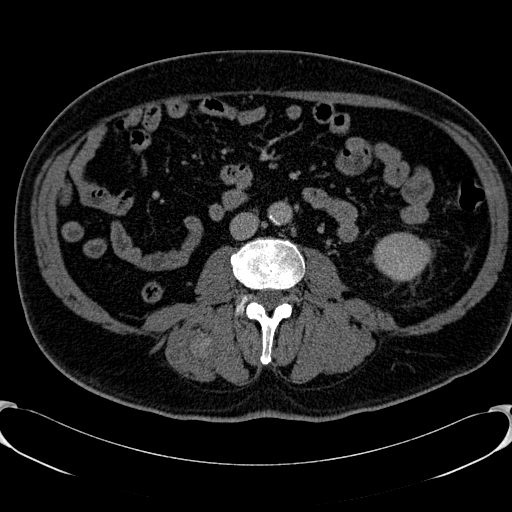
Picture 1: Contrast-enhanced CT (venous phase), axial slice, soft-tissue window (W 450, L 110).
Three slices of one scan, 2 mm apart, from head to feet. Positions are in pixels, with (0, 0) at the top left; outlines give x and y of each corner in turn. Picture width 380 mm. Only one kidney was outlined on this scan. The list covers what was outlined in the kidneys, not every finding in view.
FINDINGS: The left kidney is seen (46 × 38 mm); <outline>409 232 425 240 433 253 421 273 410 281 392 280 373 262 373 252 377 243 390 233</outline>.
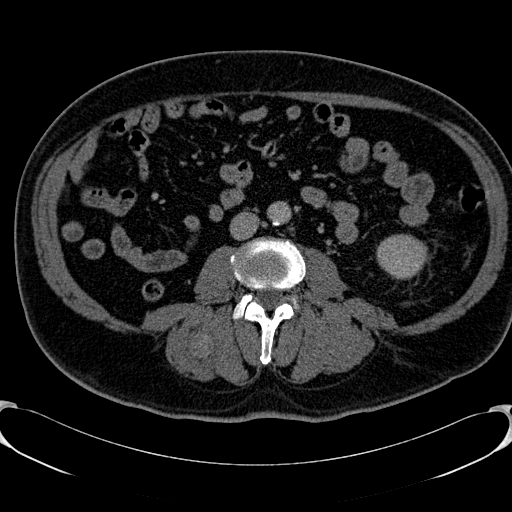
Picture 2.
FINDINGS: The picture shows the left kidney, 39 × 34 mm; <outline>395 234 409 234 418 239 426 247 428 257 417 274 406 279 398 279 392 277 379 266 377 260 376 254 380 243 385 237</outline>.
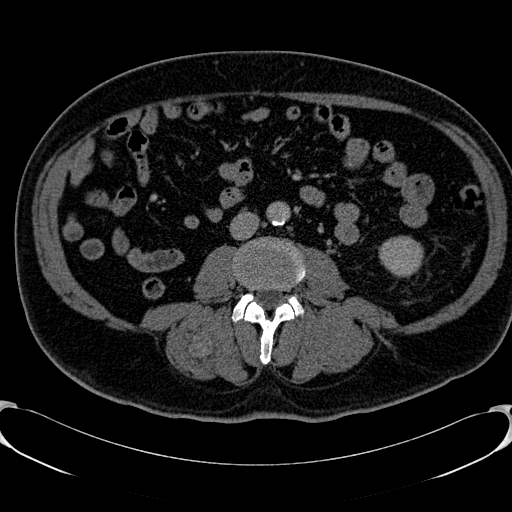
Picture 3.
FINDINGS: The picture shows the left kidney, 35 mm in long axis; <outline>408 235 416 240 423 248 421 265 417 272 408 277 397 277 393 275 380 263 378 249 385 239 392 236</outline>.